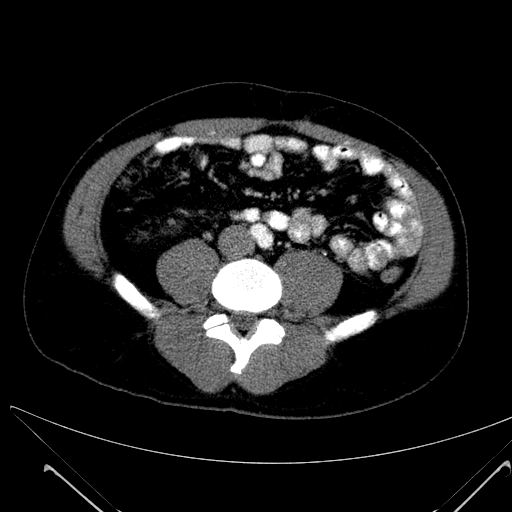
TECHNIQUE: Axial slice of a contrast-enhanced CT, soft-tissue window (W 300, L 70).
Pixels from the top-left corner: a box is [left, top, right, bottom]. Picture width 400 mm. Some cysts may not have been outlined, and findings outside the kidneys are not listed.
FINDINGS: Small part of the right kidney: box [171, 222, 174, 224].